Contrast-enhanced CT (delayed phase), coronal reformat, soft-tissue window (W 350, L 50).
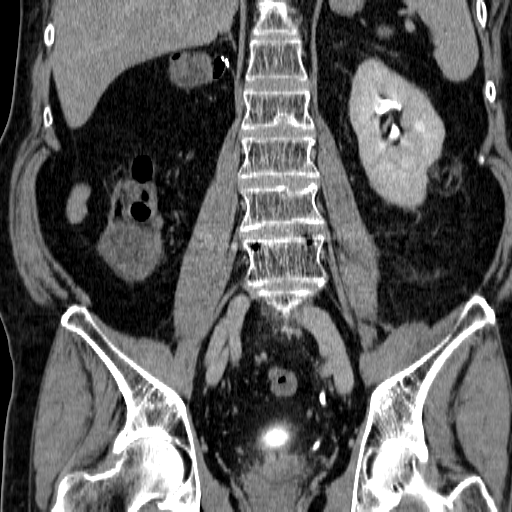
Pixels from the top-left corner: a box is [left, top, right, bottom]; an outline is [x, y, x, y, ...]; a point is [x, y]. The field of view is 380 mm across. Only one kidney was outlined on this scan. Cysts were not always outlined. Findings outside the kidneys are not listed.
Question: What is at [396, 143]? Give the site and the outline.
Answer: Left kidney, 11.8 cm in long axis, averaging 120 HU; outline [369, 57, 376, 57, 424, 92, 443, 122, 445, 135, 441, 153, 427, 172, 426, 193, 423, 202, 415, 209, 403, 209, 382, 198, 370, 184, 360, 158, 358, 137, 349, 115, 352, 78, 358, 65].
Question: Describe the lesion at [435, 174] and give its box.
Answer: Edge of the mass in the left kidney, 1.0 × 0.6 cm; box [429, 165, 438, 177].